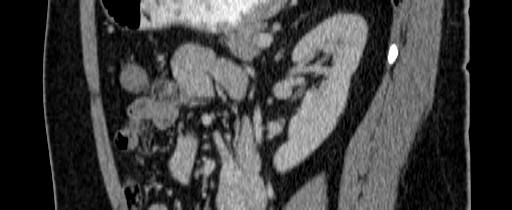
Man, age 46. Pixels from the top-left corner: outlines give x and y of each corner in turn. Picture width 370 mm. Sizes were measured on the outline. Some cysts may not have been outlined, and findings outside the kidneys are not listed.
FINDINGS: The picture shows the left kidney, <outline>340 11 359 14 365 22 367 34 359 63 350 77 344 110 332 132 317 148 298 165 280 173 273 162 275 152 287 139 288 125 305 92 324 79 323 75 316 71 297 71 292 58 293 50 311 28</outline>.
Sagittal reformat of a contrast-enhanced CT, soft-tissue window.